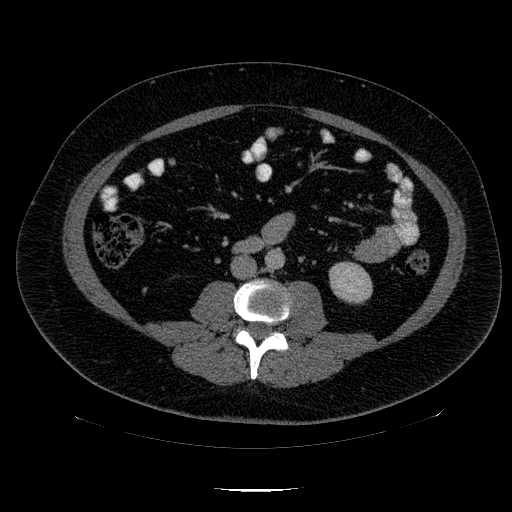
Picture 1: Contrast-enhanced CT, axial slice, soft-tissue window.
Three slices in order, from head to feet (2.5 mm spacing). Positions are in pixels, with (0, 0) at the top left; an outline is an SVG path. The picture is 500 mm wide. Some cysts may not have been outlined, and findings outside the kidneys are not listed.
The left kidney is seen (50 × 39 mm); outline M349 261L360 264L369 274L372 281V293L369 299L362 304H351L338 299L330 289L328 272L333 264Z.
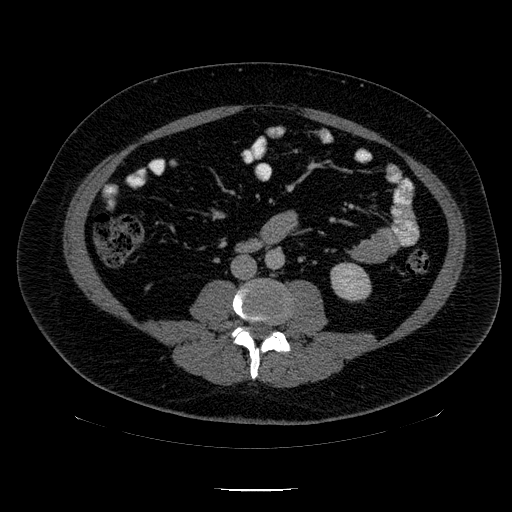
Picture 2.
The left kidney is seen (46 mm in long axis); outline M344 262L353 263L362 267L368 275L371 284V291L369 296L361 301L351 302L337 296L331 286L330 270L334 265Z.
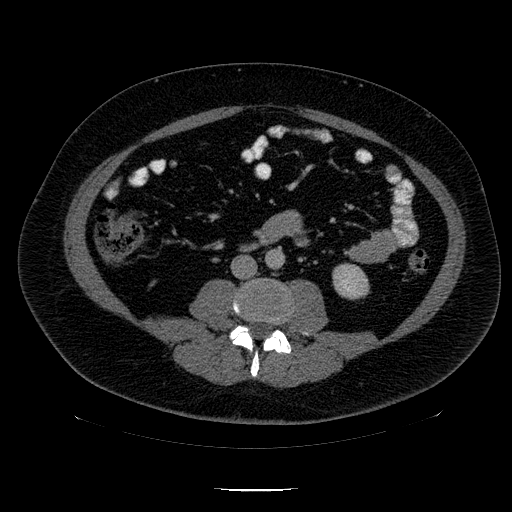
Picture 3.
The picture shows the left kidney, 43 mm in long axis; outline M345 263L355 264L359 266L363 271L368 279L369 284V293L364 297L358 299H347L340 296L334 289L333 285L332 273L334 267Z.